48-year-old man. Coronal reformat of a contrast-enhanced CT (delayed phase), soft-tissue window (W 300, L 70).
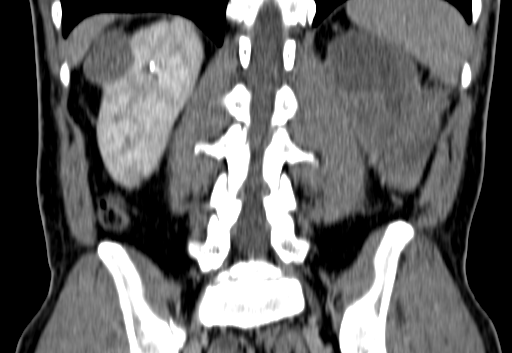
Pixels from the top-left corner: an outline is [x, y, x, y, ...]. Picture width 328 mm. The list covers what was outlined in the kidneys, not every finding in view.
- Right kidney: 11.7 × 5.4 cm, about 125 HU; outline [166, 16, 182, 16, 196, 26, 203, 44, 203, 60, 196, 84, 172, 126, 158, 169, 139, 186, 125, 188, 111, 178, 98, 147, 96, 124, 102, 101, 101, 86, 123, 79, 135, 66, 131, 34, 140, 26]
- Outer part of the tumor in the left kidney: 11.2 × 6.6 cm; outline [350, 29, 368, 31, 385, 42, 397, 45, 410, 53, 416, 62, 421, 84, 426, 87, 439, 85, 448, 92, 448, 105, 440, 117, 438, 136, 428, 155, 419, 183, 412, 191, 401, 192, 382, 183, 375, 169, 369, 165, 368, 157, 352, 130, 346, 99, 339, 93, 324, 63, 330, 42, 337, 35, 347, 32]